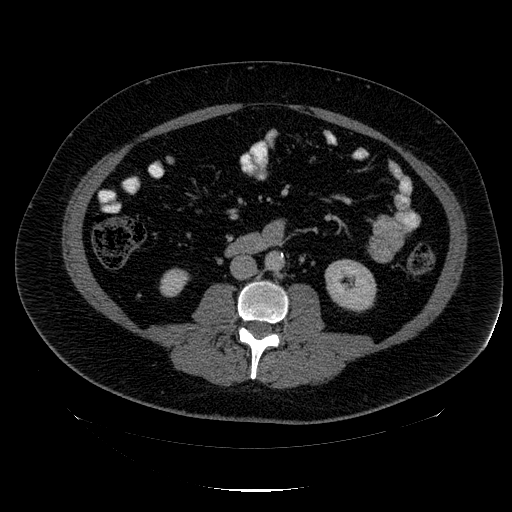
Axial slice of a contrast-enhanced CT, soft-tissue window (W 450, L 110).
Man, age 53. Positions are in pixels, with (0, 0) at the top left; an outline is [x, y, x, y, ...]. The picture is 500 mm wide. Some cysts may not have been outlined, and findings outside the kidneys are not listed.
The picture shows the right kidney, 3.5 × 2.5 cm; outline [174, 268, 178, 268, 187, 271, 190, 276, 190, 279, 188, 280, 183, 289, 177, 296, 168, 297, 161, 295, 158, 287, 161, 277, 166, 270]. Left kidney: 5.9 × 4.7 cm; outline [349, 259, 359, 262, 369, 269, 376, 286, 375, 301, 370, 309, 356, 312, 344, 309, 333, 302, 327, 292, 324, 276, 329, 264, 337, 260].